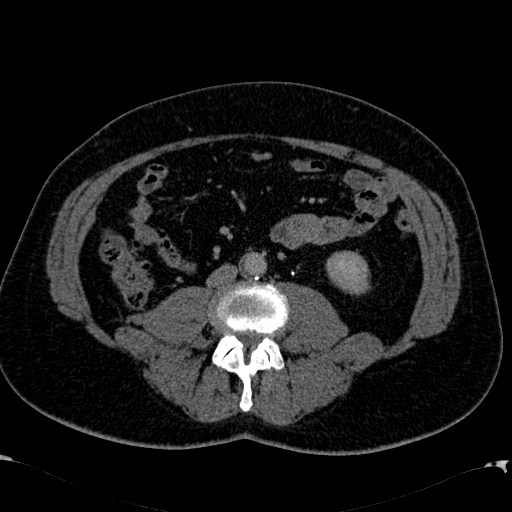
Picture 1: Contrast-enhanced CT (delayed phase), axial slice, soft-tissue window (W 450, L 110), mean of 3 thin slices.
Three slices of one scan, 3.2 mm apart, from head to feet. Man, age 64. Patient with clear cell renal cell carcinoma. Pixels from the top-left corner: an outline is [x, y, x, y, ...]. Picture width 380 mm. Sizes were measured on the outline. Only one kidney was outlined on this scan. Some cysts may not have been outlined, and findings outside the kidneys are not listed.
- Left kidney: 3.9 × 3.0 cm, mean 100 HU; outline [342, 251, 358, 252, 365, 260, 369, 269, 370, 289, 364, 293, 351, 294, 331, 283, 327, 275, 325, 265, 326, 259, 333, 253]
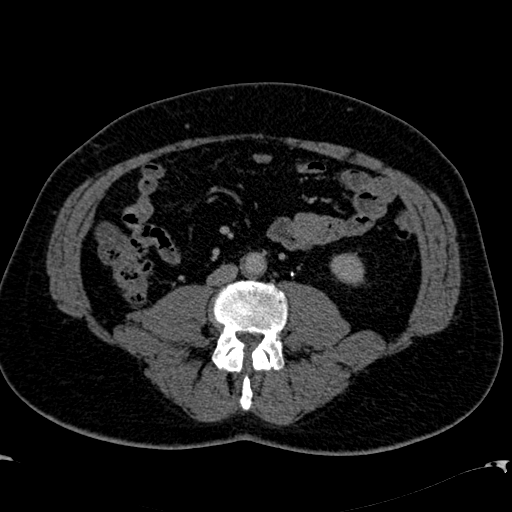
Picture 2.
- Left kidney: 3.1 × 2.3 cm, mean 90 HU; outline [345, 253, 357, 254, 361, 260, 365, 271, 364, 283, 354, 286, 344, 283, 335, 278, 329, 266, 332, 256]
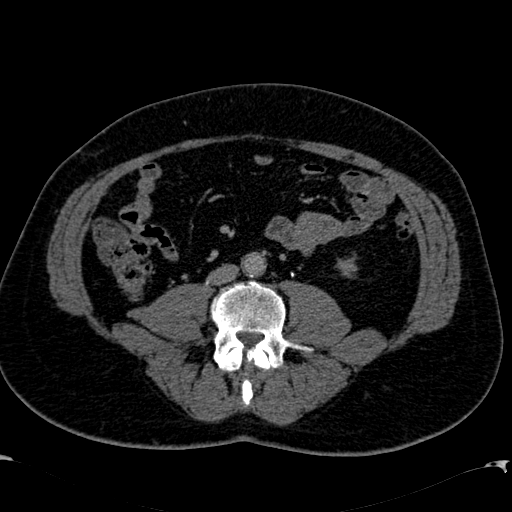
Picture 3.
- Left kidney: 1.6 cm in long axis, averaging 65 HU; outline [351, 258, 354, 258, 354, 265, 356, 269, 355, 271, 351, 272, 351, 277, 349, 277, 343, 275, 342, 270, 338, 266, 338, 262, 339, 260, 343, 261]